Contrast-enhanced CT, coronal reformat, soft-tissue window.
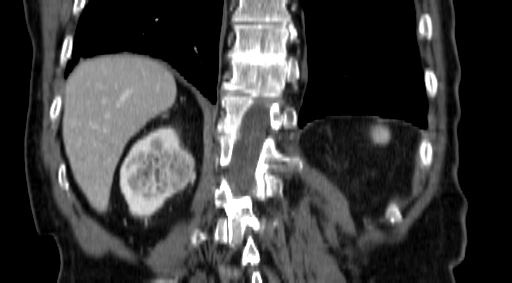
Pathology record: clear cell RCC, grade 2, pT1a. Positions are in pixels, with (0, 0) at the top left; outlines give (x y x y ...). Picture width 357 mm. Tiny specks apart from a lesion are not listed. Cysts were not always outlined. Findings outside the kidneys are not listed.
The picture shows the right kidney, outline (168 126 178 134 181 145 148 151 133 164 129 180 144 196 168 199 154 213 141 218 135 217 129 210 120 188 119 168 133 144 154 129). A mass in the middle part of the right kidney is seen (48 × 34 mm); outline (162 147 183 147 189 151 195 161 194 175 180 192 169 196 144 196 130 181 133 164 148 151).